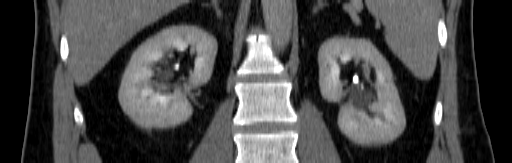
TECHNIQUE: Coronal reformat of a delayed-phase CT, soft-tissue window (W 450, L 110).
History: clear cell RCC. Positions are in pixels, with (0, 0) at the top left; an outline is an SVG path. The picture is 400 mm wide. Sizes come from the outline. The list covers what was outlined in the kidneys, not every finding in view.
FINDINGS:
1. Right kidney: 93 × 65 mm; outline M186 22L192 26H200L214 36L217 49L210 79L200 88L195 90L190 97L192 110L190 117L174 127H154L148 130L138 126L125 114L118 97L120 80L131 55L141 42L166 26Z.
2. The left kidney is seen (96 × 57 mm); outline M334 35L367 38L388 62L405 116V126L395 139L378 146H361L352 142L340 130L337 123L339 106L323 98L319 85L318 51L325 39Z.